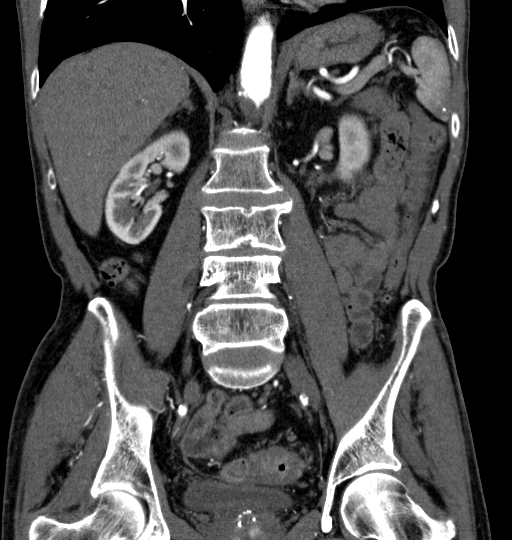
Coronal reformat of an arterial-phase CT, soft-tissue window (W 450, L 110).
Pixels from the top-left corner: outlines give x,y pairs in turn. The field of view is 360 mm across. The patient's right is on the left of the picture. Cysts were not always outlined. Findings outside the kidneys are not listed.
[{"finding": "right kidney", "outline": "(174,130,186,133,189,139,189,158,185,167,169,177,165,176,167,170,164,168,160,173,149,175,151,180,159,178,156,190,162,191,163,195,160,203,162,212,154,229,139,243,127,243,117,239,107,225,104,205,109,186,119,167,160,135)"}, {"finding": "left kidney", "details": "48 mm in long axis, mean 160 HU", "outline": "(345,113,354,113,361,117,366,124,370,140,368,161,355,177,349,179,340,179,334,170,339,158,338,122)"}]